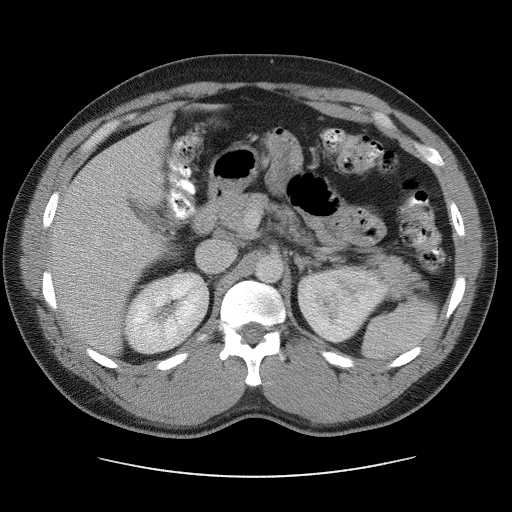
Axial slice of a contrast-enhanced CT, soft-tissue window.
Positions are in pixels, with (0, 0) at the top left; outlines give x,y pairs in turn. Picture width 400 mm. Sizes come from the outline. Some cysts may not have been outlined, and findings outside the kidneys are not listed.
- Right kidney: 7.5 cm in long axis; outline (180,270,202,276,206,284,208,301,204,316,180,344,158,351,145,350,135,345,126,329,126,317,130,303,138,291,153,280)
- Left kidney: 6.8 cm in long axis; outline (346,265,371,271,381,281,381,297,352,336,343,341,331,341,307,323,298,299,301,276)